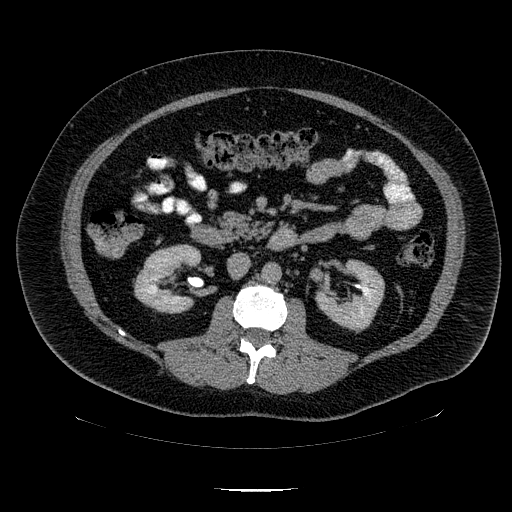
Axial slice of a contrast-enhanced CT, soft-tissue window.
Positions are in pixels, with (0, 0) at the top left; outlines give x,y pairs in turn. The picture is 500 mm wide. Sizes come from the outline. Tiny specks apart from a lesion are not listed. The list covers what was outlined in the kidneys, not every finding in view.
| Finding | Details | Position |
|---|---|---|
| Right kidney (part 1 of 2) | 7.8 cm in long axis | outline (178,244,195,247,200,253,200,269,184,265,183,269,174,271,177,277,174,286,169,282,159,286,192,297,193,304,190,309,181,312,159,312,135,297,135,279,146,257,156,250) |
| Right kidney (part 2 of 2) | 2.1 × 1.6 cm | outline (188,276,199,277,196,295,189,292,187,284,184,283) |
| Left kidney | – | outline (348,260,359,260,373,267,384,282,383,297,369,326,358,332,340,326,319,309,314,298,324,275,328,273,330,288,336,292,340,298,347,297,347,287,351,293,361,294,360,290,351,284,357,282,355,277,337,269,339,264,344,265) |